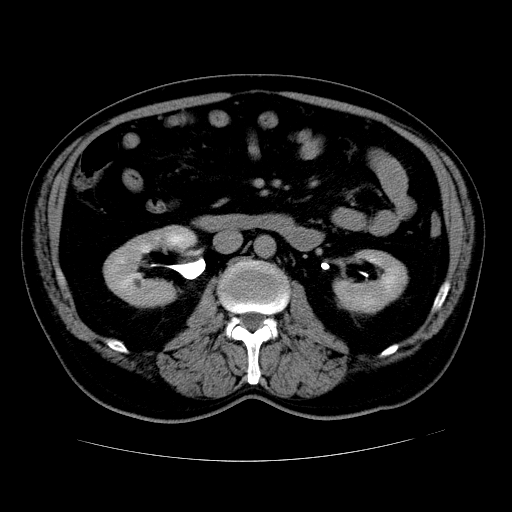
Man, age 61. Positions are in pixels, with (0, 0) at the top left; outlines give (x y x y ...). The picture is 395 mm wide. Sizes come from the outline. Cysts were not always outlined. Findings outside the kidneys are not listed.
| Finding | Details | Position |
|---|---|---|
| Right kidney | about 110 HU | outline (170 225 192 229 197 242 192 258 185 266 184 277 162 265 139 267 146 277 172 281 178 288 174 300 162 306 140 308 128 304 108 288 102 270 103 264 112 251 129 239) |
| Left kidney | 6.1 × 4.8 cm, averaging 90 HU | outline (364 249 383 251 404 265 408 279 401 296 372 314 357 314 337 306 332 281 339 273 340 265) |
Delayed-phase CT, axial slice, soft-tissue window (W 300, L 70).